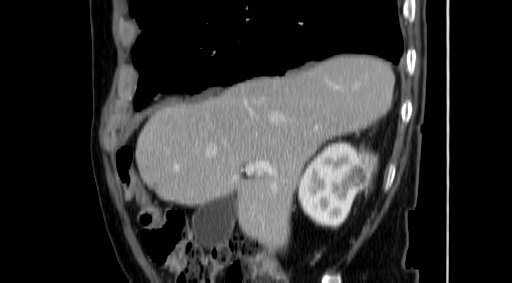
TECHNIQUE: Sagittal reformat of a contrast-enhanced CT, soft-tissue window.
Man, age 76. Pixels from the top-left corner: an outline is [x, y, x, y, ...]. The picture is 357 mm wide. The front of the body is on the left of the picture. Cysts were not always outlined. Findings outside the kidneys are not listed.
FINDINGS:
1. The picture shows the right kidney, 63 × 42 mm; outline [334, 140, 345, 140, 356, 147, 355, 156, 340, 166, 340, 182, 347, 189, 355, 190, 357, 195, 342, 224, 337, 228, 326, 228, 314, 224, 301, 210, 297, 195, 299, 181, 304, 168, 319, 151].
2. A tumor in the middle part of the right kidney is seen (33 × 25 mm); outline [369, 147, 379, 156, 379, 164, 372, 188, 362, 189, 358, 192, 355, 189, 349, 189, 341, 182, 340, 168, 355, 156, 357, 151].
IMPRESSION: Tissue diagnosis of the tumor in the middle part of the right kidney: renal cell carcinoma of the clear cell type.